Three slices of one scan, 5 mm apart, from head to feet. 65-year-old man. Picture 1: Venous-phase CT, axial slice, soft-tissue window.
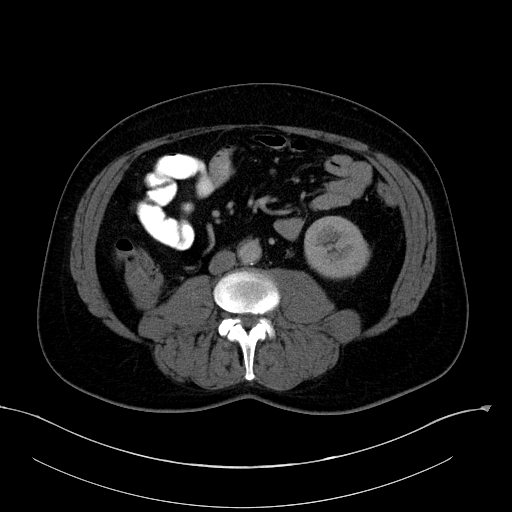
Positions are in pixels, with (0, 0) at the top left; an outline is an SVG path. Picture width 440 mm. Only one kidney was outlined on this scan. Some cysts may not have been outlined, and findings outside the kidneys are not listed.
Left kidney: 6.0 cm in long axis; outline M343 217L358 227L366 240L370 256L366 265L354 277H325L307 263L304 248L306 230L319 218Z.
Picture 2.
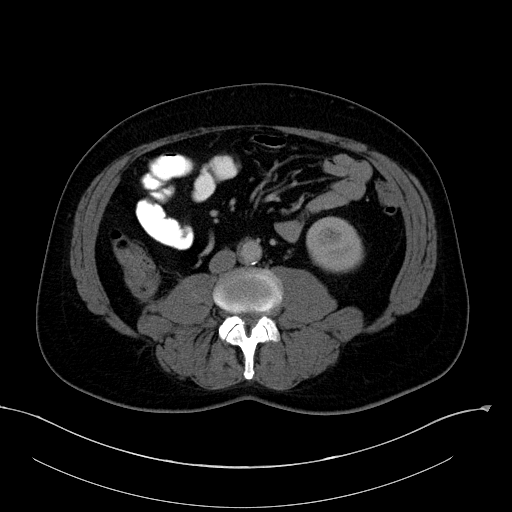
The left kidney is seen (5.5 × 4.8 cm); outline M334 216L353 225L364 251V257L359 266L353 270L336 273L323 270L312 263L306 247V234L312 223L323 217Z.
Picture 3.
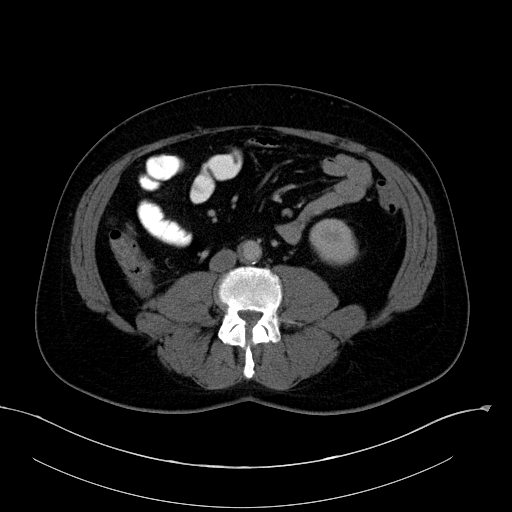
Left kidney: 4.7 × 3.9 cm; outline M326 218L338 219L346 223L352 230L358 249L357 257L351 262L339 265L326 263L320 260L313 250L309 239L310 230L313 225Z.